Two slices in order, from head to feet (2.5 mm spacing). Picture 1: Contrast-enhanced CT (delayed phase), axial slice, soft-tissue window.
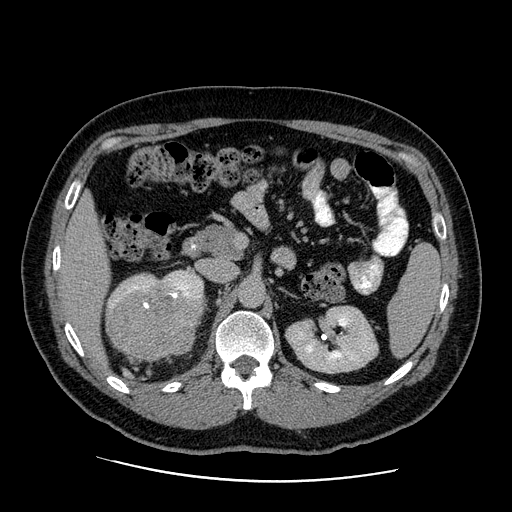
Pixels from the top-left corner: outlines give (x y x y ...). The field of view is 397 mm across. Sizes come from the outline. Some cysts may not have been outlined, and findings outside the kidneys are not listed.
Right kidney: outline (188 268 203 281 204 297 190 277 183 274 177 279 168 277 134 289 112 310 105 312 111 291 120 281 134 274 148 272 160 279 172 271). The picture shows the region outlined for the tumor in the right kidney, outline (182 275 190 277 205 300 205 308 188 352 146 361 125 354 112 345 105 331 105 313 133 289 168 278 177 280). The left kidney is seen (75 × 53 mm); outline (350 306 361 311 369 323 378 350 366 366 359 369 327 373 310 369 297 359 285 339 286 327 306 318 314 321 317 328 314 334 319 337 322 332 318 319 333 307).
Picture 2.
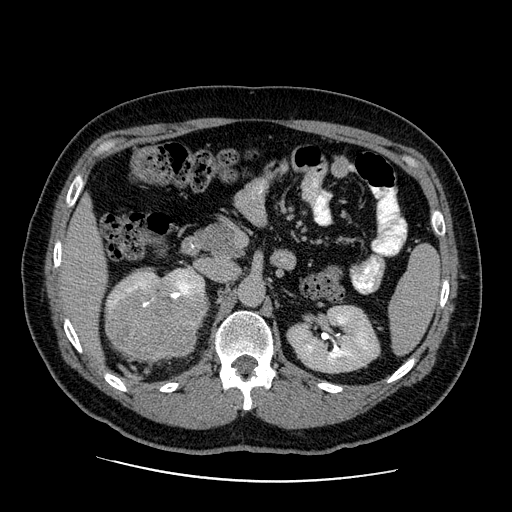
The picture shows the right kidney, outline (142 267 154 268 161 277 176 268 190 267 203 277 205 284 205 293 189 275 166 274 159 280 133 288 112 309 105 311 106 297 112 286 134 269). The region outlined for the tumor in the right kidney is seen; outline (166 275 189 275 191 280 205 293 209 303 208 310 197 330 193 350 185 357 173 357 155 362 134 360 114 350 105 334 105 311 113 309 119 299 136 287 159 281). The left kidney is seen (75 mm in long axis); outline (349 305 362 309 369 319 380 349 378 356 365 367 336 373 311 369 297 358 286 337 291 326 306 321 314 325 318 317 332 307).
Tissue diagnosis of the tumor in the right kidney: clear cell RCC.